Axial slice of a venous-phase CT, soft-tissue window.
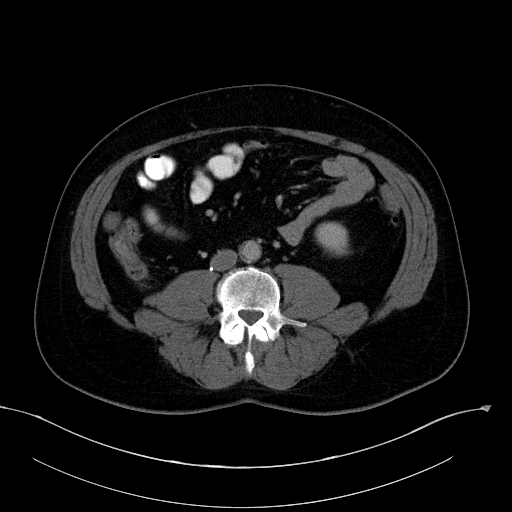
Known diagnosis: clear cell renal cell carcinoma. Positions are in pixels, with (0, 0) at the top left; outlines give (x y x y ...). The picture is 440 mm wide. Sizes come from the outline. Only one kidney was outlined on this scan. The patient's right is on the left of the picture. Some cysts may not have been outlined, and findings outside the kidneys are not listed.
The picture shows the left kidney, 36 × 28 mm; outline (324 222 336 222 344 226 348 236 350 252 341 256 334 256 326 252 316 241 314 236 317 225).